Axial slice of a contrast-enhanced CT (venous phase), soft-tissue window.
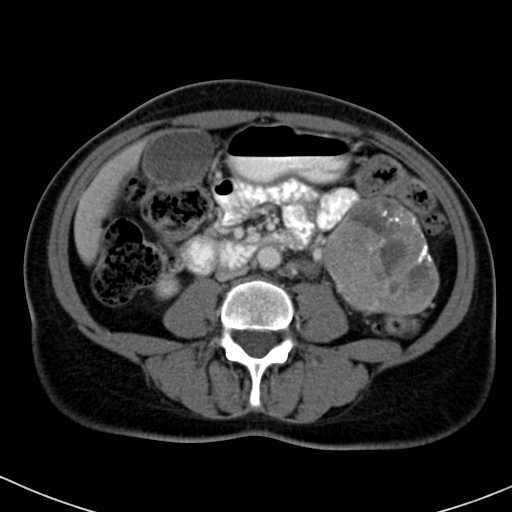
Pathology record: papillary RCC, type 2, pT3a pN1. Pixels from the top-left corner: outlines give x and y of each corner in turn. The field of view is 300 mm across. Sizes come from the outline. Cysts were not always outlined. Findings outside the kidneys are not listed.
The right kidney is seen (16 × 12 mm); <outline>161 279 174 279 178 281 179 287 178 292 174 295 167 298 160 298 156 296 155 285 157 281</outline>. The picture shows a mass in the left kidney, 76 × 61 mm; <outline>362 198 394 198 414 214 437 267 439 279 437 292 430 306 423 311 410 315 366 312 353 309 336 291 322 260 328 234 354 203</outline>.